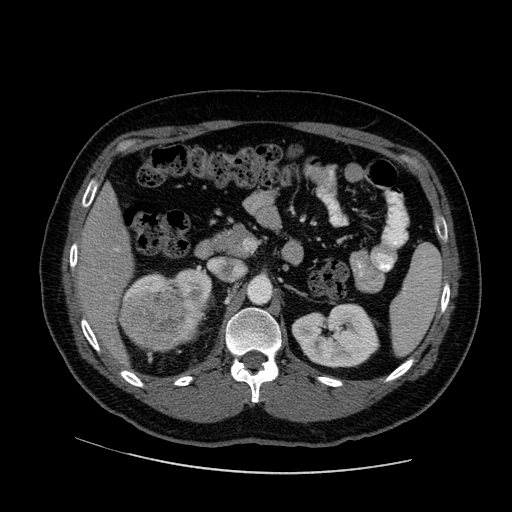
Picture 1: Axial slice of a contrast-enhanced CT, soft-tissue window (W 450, L 110).
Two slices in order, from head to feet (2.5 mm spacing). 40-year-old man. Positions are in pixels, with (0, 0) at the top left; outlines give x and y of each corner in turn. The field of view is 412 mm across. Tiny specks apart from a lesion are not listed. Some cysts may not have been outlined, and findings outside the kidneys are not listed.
FINDINGS:
1. The picture shows the region outlined for the tumor in the right kidney, <outline>164 284 180 290 198 309 200 320 195 339 165 351 140 349 125 334 118 321 124 301 141 289 154 289</outline>.
2. The right kidney is seen (mean 155 HU); <outline>198 268 206 271 212 282 207 306 200 319 198 308 187 301 182 292 167 283 154 288 141 289 123 302 125 292 133 281 155 272 170 278 183 269</outline>.
3. The left kidney is seen (72 × 53 mm, about 175 HU); <outline>343 304 363 308 373 325 378 345 362 363 334 367 315 363 309 360 292 333 295 320 310 313 320 313 326 318 331 309</outline>.
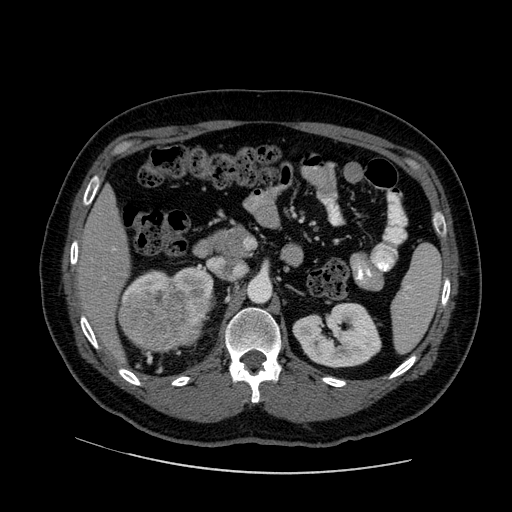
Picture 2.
FINDINGS:
1. The region outlined for the tumor in the right kidney is seen; <outline>171 285 200 297 211 305 211 308 203 319 201 334 195 345 179 346 163 352 136 347 124 334 117 319 121 304 133 292 145 286</outline>.
2. The right kidney is seen (averaging 160 HU); <outline>198 267 207 270 212 277 211 304 198 295 167 283 141 287 121 303 121 297 130 282 149 270 162 270 170 276 182 268</outline>.
3. The picture shows the left kidney, 73 × 54 mm, about 175 HU; <outline>344 303 362 306 377 330 380 347 363 363 333 367 310 360 293 333 294 322 309 315 319 316 322 334 336 344 340 332 348 326 344 322 331 325 329 319 332 309</outline>.
IMPRESSION: Pathology of the tumor in the right kidney: clear cell renal cell carcinoma.